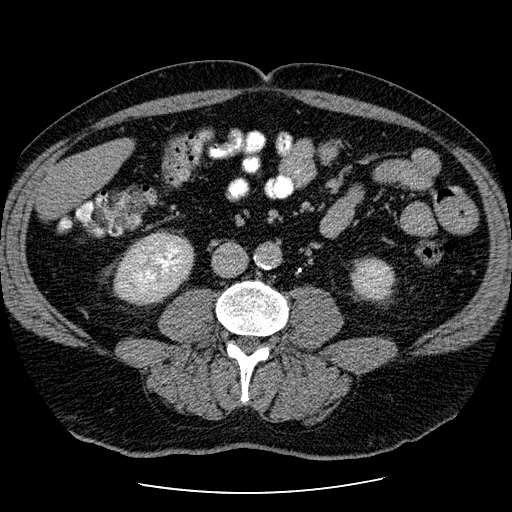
Picture 1: Axial slice of a contrast-enhanced CT (delayed phase), soft-tissue window.
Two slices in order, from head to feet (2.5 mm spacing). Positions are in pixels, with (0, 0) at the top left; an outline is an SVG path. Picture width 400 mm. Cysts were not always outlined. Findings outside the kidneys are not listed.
FINDINGS:
1. The picture shows the right kidney, 72 mm in long axis; outline M164 231L183 237L189 242L194 252L193 265L187 279L172 294L160 301L144 305L134 304L114 295L113 280L117 266L124 253L135 240L151 233Z.
2. Left kidney: 40 × 36 mm; outline M365 257H375L392 266L396 279L389 299L374 301L361 299L354 294L350 274L354 260Z.
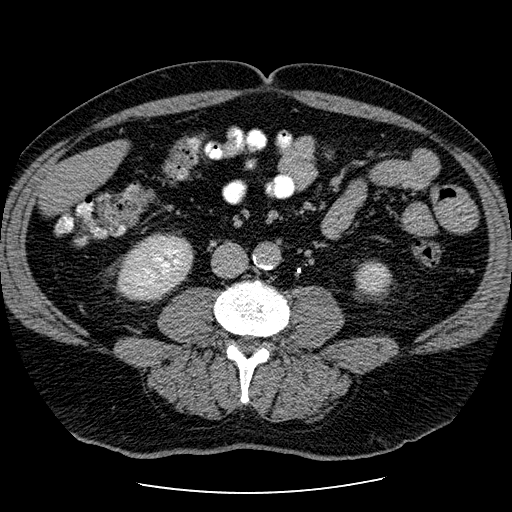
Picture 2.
FINDINGS:
1. The right kidney is seen (69 × 47 mm); outline M155 233H167L185 238L193 251L192 263L186 277L173 290L160 299L149 301L128 299L116 292V281L123 258L136 242Z.
2. The picture shows the left kidney, 33 × 30 mm; outline M366 260H377L386 265L392 275V282L387 295L378 299L366 297L356 290L353 274L358 264Z.